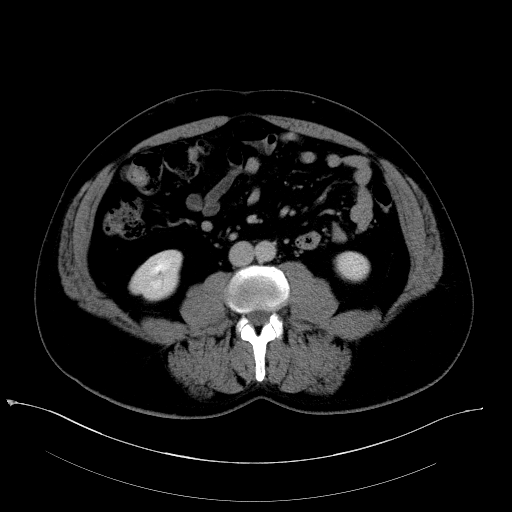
Picture 1: Contrast-enhanced CT, axial slice, soft-tissue window.
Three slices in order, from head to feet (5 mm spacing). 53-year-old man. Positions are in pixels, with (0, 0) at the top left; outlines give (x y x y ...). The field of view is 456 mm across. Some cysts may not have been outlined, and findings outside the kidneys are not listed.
The right kidney is seen (5.9 × 3.9 cm); outline (166 249 181 251 183 260 178 286 173 294 159 301 147 301 141 295 131 294 128 288 131 276 149 256). The picture shows the left kidney, 3.5 × 2.8 cm; outline (345 251 355 251 364 255 370 262 369 274 365 279 354 283 342 279 334 270 333 261 335 255).
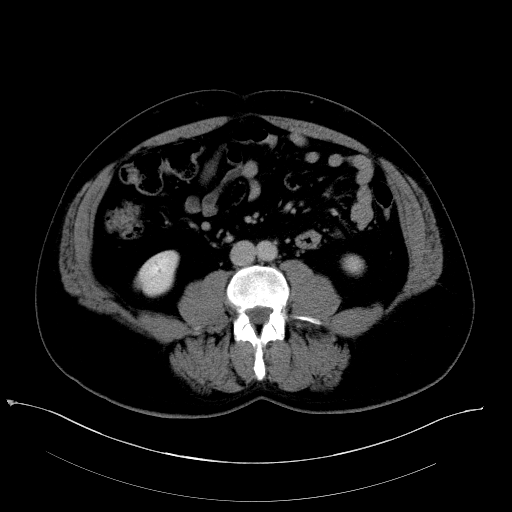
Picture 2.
The right kidney is seen (5.0 × 3.4 cm); outline (173 249 178 252 179 258 171 289 162 295 153 297 136 290 133 282 142 264 152 255). The picture shows the left kidney, 2.4 cm in long axis; outline (344 254 356 254 364 259 365 269 362 274 348 274 341 268 340 260).
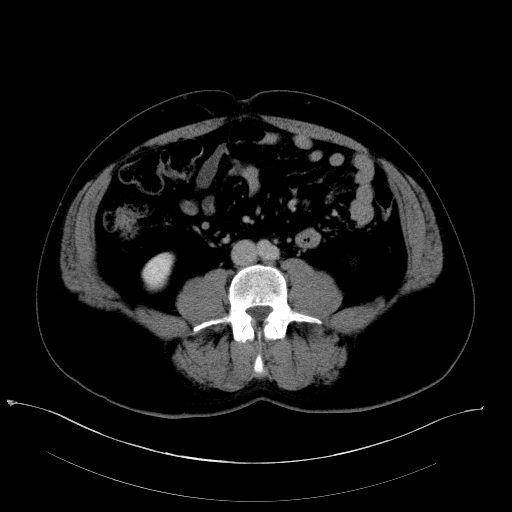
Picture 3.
The picture shows the right kidney, 4.0 cm in long axis; outline (164 252 172 253 174 256 173 265 166 285 159 290 147 290 141 275 144 264 157 254).